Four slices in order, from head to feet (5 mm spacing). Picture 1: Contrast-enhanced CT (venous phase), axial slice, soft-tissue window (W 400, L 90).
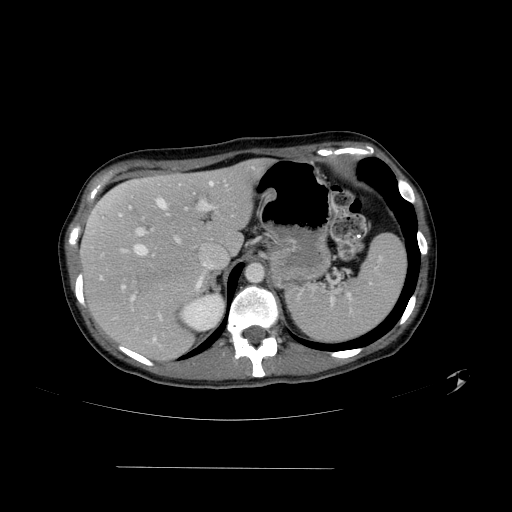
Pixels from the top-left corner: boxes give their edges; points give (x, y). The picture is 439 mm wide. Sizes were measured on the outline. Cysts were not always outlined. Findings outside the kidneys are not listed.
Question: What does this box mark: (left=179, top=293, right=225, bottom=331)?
Answer: Right kidney, 4.3 cm in long axis.
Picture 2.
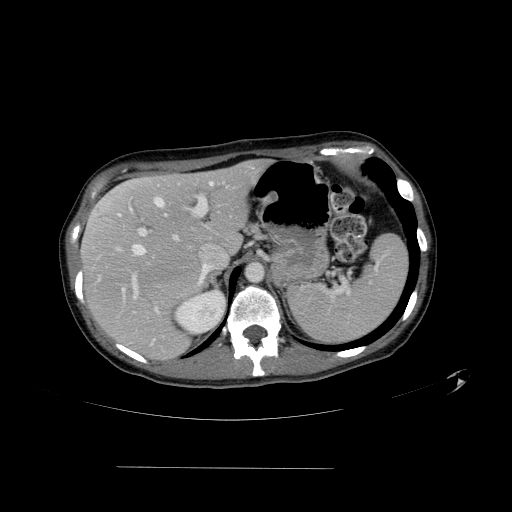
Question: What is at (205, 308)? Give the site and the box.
Answer: Right kidney, 4.9 × 3.3 cm; box (left=173, top=290, right=226, bottom=335).
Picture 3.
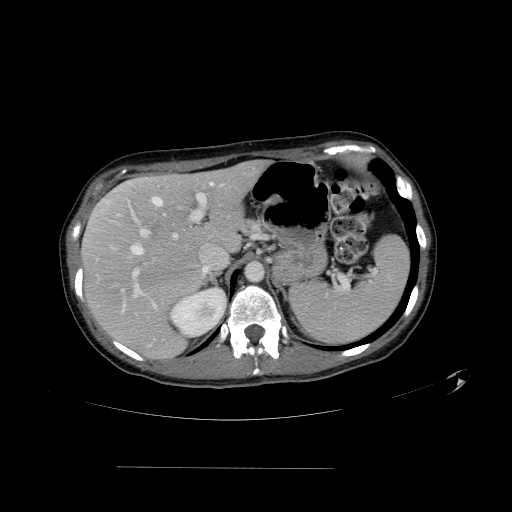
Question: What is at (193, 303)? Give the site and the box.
Answer: Right kidney, 5.4 × 3.7 cm; box (left=169, top=287, right=226, bottom=338).
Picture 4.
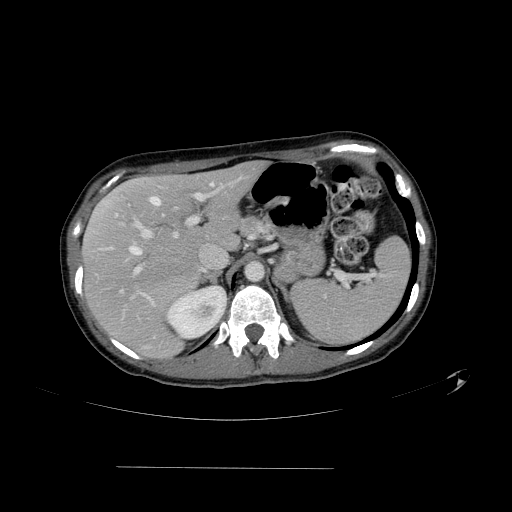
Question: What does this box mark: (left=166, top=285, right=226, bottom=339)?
Answer: Right kidney, 5.8 × 3.9 cm.